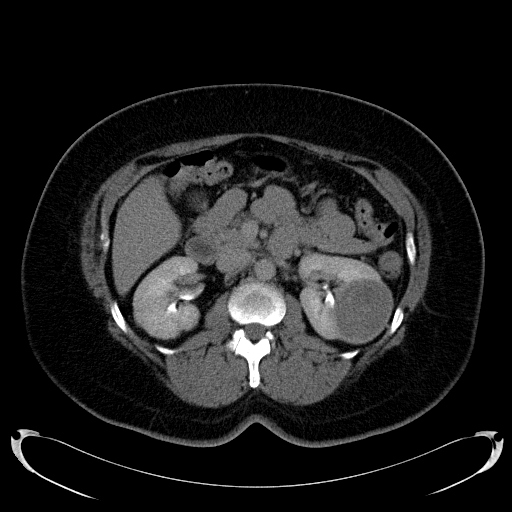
Axial slice of a contrast-enhanced CT, soft-tissue window (W 400, L 90).
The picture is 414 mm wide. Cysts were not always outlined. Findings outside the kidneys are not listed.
| Finding | Details |
|---|---|
| Right kidney | 7.2 cm in long axis |
| Left kidney | mean 115 HU |
| Mass in the left kidney | 5.7 cm in long axis, averaging 50 HU |
Tissue diagnosis of the mass in the left kidney: papillary RCC.